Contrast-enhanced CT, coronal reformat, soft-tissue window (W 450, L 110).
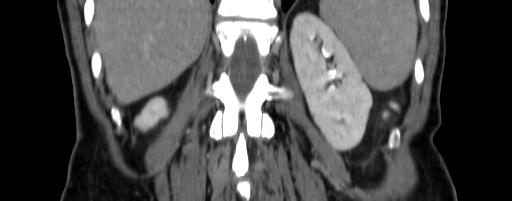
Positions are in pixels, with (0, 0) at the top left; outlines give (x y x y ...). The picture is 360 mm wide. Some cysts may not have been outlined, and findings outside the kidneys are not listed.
FINDINGS:
1. The picture shows the right kidney, 3.0 cm in long axis, about 180 HU; outline (153 96 163 96 169 105 170 111 169 115 153 129 142 132 135 129 133 125 133 120 145 102).
2. The left kidney is seen (10.3 × 4.5 cm, about 190 HU); outline (299 13 315 15 332 30 348 51 370 92 371 105 363 136 357 144 345 151 332 147 312 119 295 72 290 31 294 17).